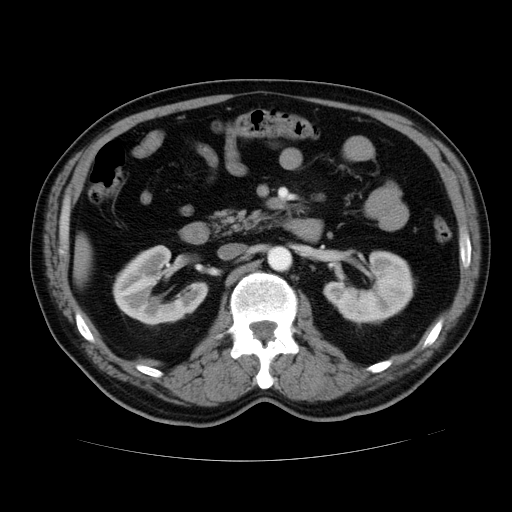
Picture 1: Contrast-enhanced CT, axial slice, soft-tissue window (W 350, L 50).
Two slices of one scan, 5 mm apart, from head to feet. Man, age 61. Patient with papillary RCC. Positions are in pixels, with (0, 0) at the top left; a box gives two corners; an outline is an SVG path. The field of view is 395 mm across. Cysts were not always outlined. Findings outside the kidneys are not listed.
FINDINGS:
1. The picture shows the right kidney, outline M161 245L170 251V262L178 258L185 264L167 280H159L152 295L165 293L162 300L169 301L197 281L206 283L207 293L195 310L182 318L151 325L123 313L115 300L113 286L118 272L141 252Z.
2. The left kidney is seen (71 × 55 mm); outline M373 251H385L401 257L408 265L413 279L412 296L401 310L381 321L358 323L347 319L323 292L326 284L343 274L351 285L360 289L370 288L373 282L358 266L367 261Z.
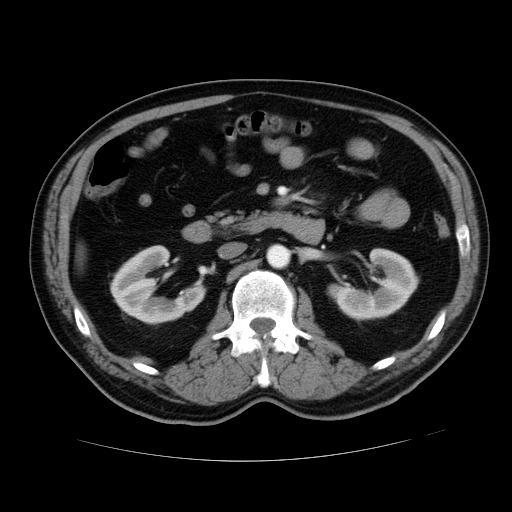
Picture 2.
FINDINGS:
1. Right kidney (part 1 of 2): outline M160 245L169 252V264L153 269L147 276L160 277L168 268L175 267V269L166 280L158 281L154 296L173 298L199 279L205 293L195 308L182 316L150 324L123 312L112 295L110 285L123 262L144 249Z.
2. The right kidney (part 2 of 2) is seen (6 × 4 mm); box x1=172 y1=258 x2=179 y2=263.
3. The left kidney is seen; outline M379 248L400 255L410 263L418 282L401 308L391 314L373 319H354L345 315L327 293L328 286L342 277H345L343 281L357 288L375 289L377 285L368 277L365 263L369 261V252Z.